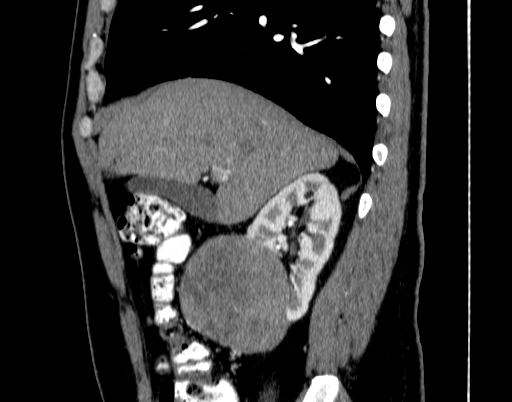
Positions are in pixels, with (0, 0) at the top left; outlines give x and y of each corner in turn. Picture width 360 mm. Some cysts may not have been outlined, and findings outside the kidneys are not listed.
FINDINGS:
1. A right renal mass is seen (9.0 cm in long axis); <outline>232 233 252 237 277 254 285 267 289 289 285 313 289 326 283 338 271 350 238 354 194 330 183 316 179 288 184 266 195 250 211 237</outline>.
2. The picture shows the right kidney, <outline>306 173 321 173 337 190 341 208 340 222 332 252 318 276 306 312 297 320 289 321 286 313 290 296 287 272 289 272 289 264 295 257 287 252 280 259 261 241 245 234 262 207 279 190</outline>.
IMPRESSION: The right renal mass proved to be chromophobe RCC.
Sagittal reformat of a contrast-enhanced CT (arterial phase), soft-tissue window.